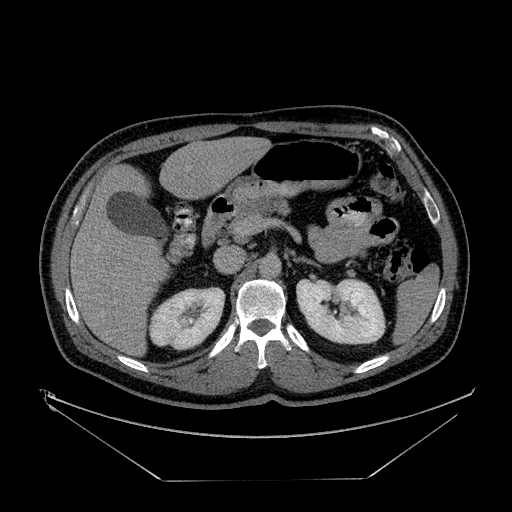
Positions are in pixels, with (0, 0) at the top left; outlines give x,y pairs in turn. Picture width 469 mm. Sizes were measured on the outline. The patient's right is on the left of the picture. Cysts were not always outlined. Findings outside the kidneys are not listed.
[{"finding": "right kidney", "details": "8.1 × 5.2 cm", "outline": "(218,287,223,291,224,301,219,323,200,344,177,350,169,345,159,346,152,343,149,335,150,319,156,307,166,298,188,288)"}, {"finding": "left kidney", "details": "9.2 cm in long axis", "outline": "(303,278,323,279,335,284,345,278,354,278,367,283,381,304,385,320,384,332,377,341,367,344,343,344,328,340,314,332,306,322,296,300,296,284)"}]
Contrast-enhanced CT, axial slice, soft-tissue window.